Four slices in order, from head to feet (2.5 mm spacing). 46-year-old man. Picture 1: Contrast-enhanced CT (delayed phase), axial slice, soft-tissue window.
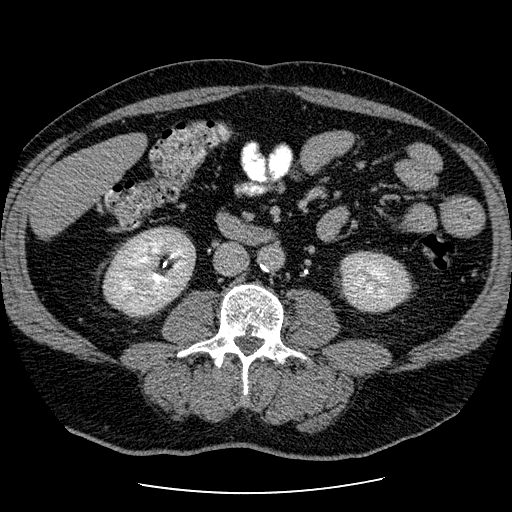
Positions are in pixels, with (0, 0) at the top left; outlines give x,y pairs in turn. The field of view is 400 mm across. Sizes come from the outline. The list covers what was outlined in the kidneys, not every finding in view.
Right kidney: 8.2 × 6.0 cm; outline (150,228,180,229,191,240,196,256,192,275,180,295,156,313,132,317,113,308,105,299,103,284,115,251,128,238). The left kidney is seen (6.1 × 4.9 cm); outline (352,252,379,252,393,257,404,266,410,277,411,291,409,298,381,312,358,310,349,304,342,293,339,269,342,259).
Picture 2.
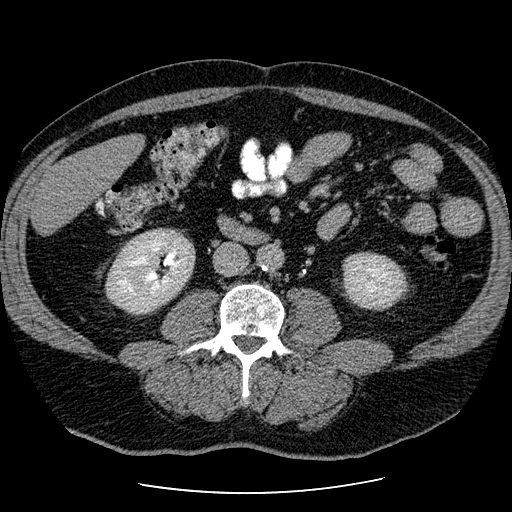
The right kidney is seen (8.0 × 5.8 cm); outline (174,228,192,242,195,251,192,274,176,297,153,312,139,315,130,314,110,303,105,293,105,284,120,247,147,230). The left kidney is seen (5.6 × 4.5 cm); outline (358,252,385,255,401,266,406,276,408,291,403,299,383,310,359,307,345,295,342,268,343,261,350,254).
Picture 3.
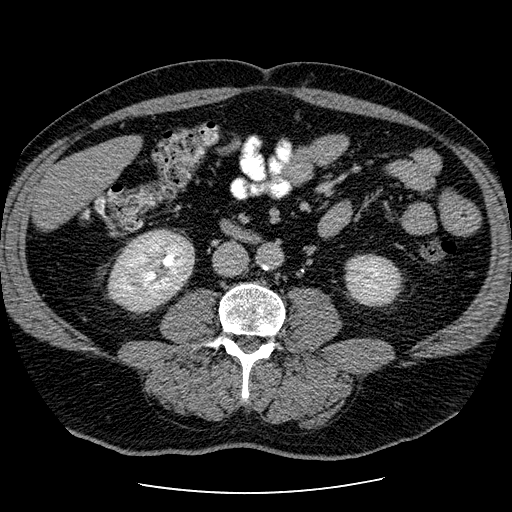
The picture shows the right kidney, 7.8 cm in long axis; outline (158,228,178,232,192,244,195,259,191,275,176,295,153,310,139,313,109,299,107,287,110,271,128,241,137,235). The left kidney is seen (5.0 × 4.1 cm); outline (371,253,392,260,403,278,403,289,396,299,384,306,369,306,350,299,344,277,345,263,350,257,355,254).
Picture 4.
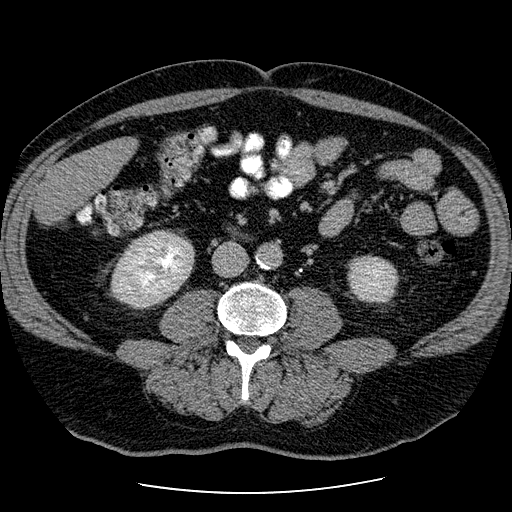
The picture shows the right kidney, 7.5 × 5.3 cm; outline (156,230,171,231,187,239,194,250,194,261,190,274,174,294,160,303,141,309,133,308,111,296,110,283,113,270,120,255,133,239). The left kidney is seen (4.5 cm in long axis); outline (371,255,391,262,398,277,394,297,382,303,356,299,350,292,348,279,350,259).